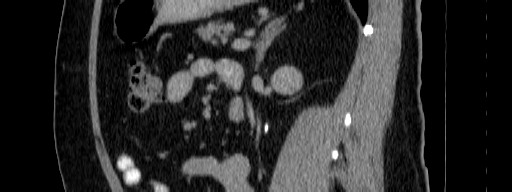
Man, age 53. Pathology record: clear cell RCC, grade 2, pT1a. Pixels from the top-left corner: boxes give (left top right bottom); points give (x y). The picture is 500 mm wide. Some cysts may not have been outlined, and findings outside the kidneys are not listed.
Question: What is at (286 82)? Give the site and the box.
Answer: Left renal mass, 33 × 31 mm, averaging 75 HU; box (270 64 302 94).
Contrast-enhanced CT, sagittal reformat, soft-tissue window (W 360, L 60).